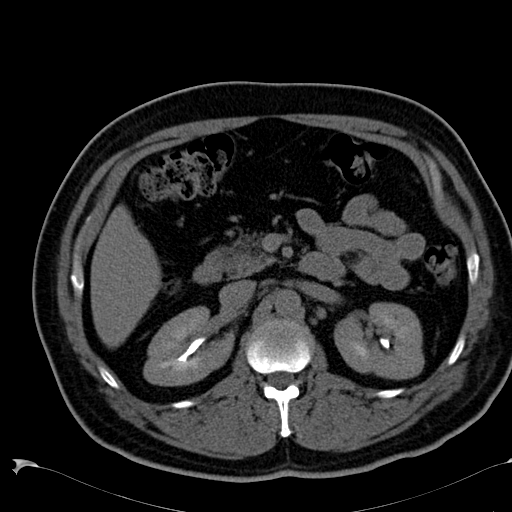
Picture 1: Contrast-enhanced CT (delayed phase), axial slice, soft-tissue window (W 450, L 110).
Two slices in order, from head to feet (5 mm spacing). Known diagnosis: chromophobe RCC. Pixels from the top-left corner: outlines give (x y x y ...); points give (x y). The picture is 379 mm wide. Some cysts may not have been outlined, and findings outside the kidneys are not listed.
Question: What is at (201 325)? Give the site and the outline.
Answer: Right kidney, 7.4 cm in long axis, about 105 HU; outline (199 306 209 309 211 316 216 317 222 325 208 340 221 337 229 330 233 331 233 345 226 362 200 380 185 385 165 386 153 384 144 377 147 351 153 336 164 322 181 312).
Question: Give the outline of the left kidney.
Answer: Outline (387 302 407 307 415 313 420 325 423 368 413 377 398 380 356 371 344 362 336 347 333 333 336 322 357 310 367 313 373 303), 7.3 × 5.8 cm, mean 80 HU.
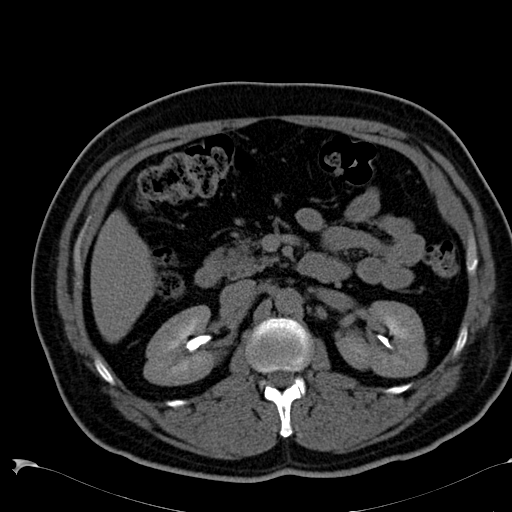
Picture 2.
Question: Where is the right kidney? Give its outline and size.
Answer: Outline (199 305 207 306 211 314 210 321 216 321 219 326 219 332 212 333 213 340 227 337 231 341 221 361 209 374 193 382 169 386 150 382 143 371 147 361 147 345 155 332 168 318 187 308), 7.1 × 5.1 cm, mean 115 HU.
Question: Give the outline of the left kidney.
Answer: Outline (375 301 402 303 415 310 423 325 427 362 423 369 406 377 385 377 370 368 360 370 343 360 335 343 335 332 340 324), 7.2 × 5.6 cm, mean 85 HU.